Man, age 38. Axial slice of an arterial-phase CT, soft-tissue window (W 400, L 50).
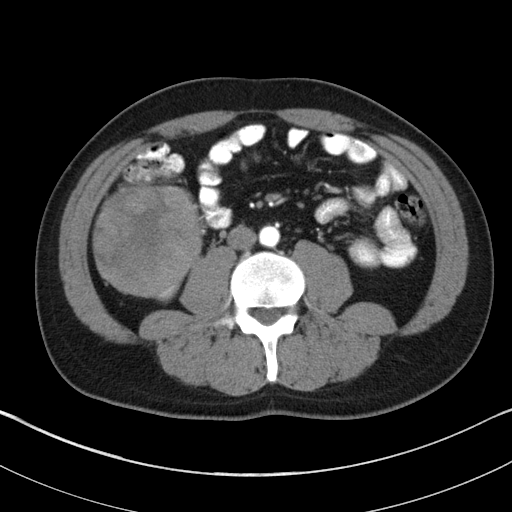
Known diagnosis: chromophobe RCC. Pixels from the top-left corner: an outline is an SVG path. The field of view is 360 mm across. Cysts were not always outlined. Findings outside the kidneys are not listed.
The picture shows a mass in the right kidney, 85 × 77 mm; outline M170 186L185 190L190 195L204 225L201 250L178 286L155 298L143 297L118 290L101 277L96 265L93 235L97 216L107 197L128 187Z. The right kidney is seen; outline M178 286L173 297L169 300L162 301L156 298L167 290Z.